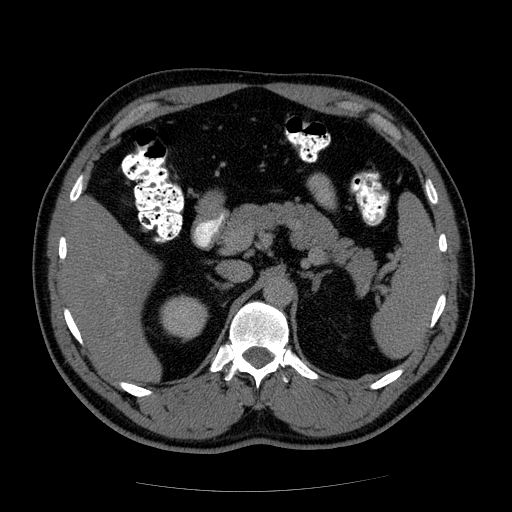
Contrast-enhanced CT (delayed phase), axial slice, soft-tissue window (W 450, L 110).
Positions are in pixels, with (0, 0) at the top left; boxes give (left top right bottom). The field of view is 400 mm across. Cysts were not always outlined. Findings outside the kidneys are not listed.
The picture shows the right kidney, 4.0 cm in long axis, about 110 HU; box (159 294 208 340).